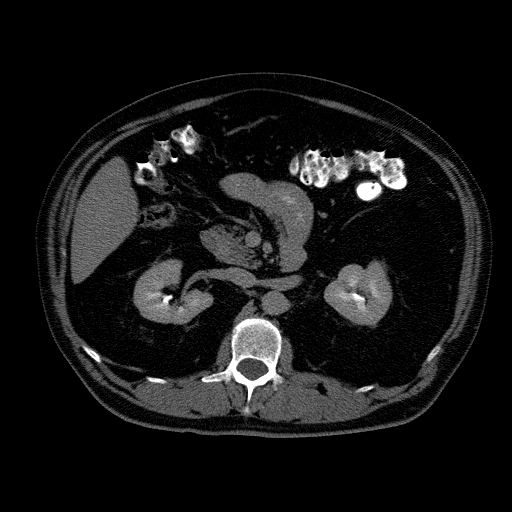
TECHNIQUE: Contrast-enhanced CT (delayed phase), axial slice, soft-tissue window.
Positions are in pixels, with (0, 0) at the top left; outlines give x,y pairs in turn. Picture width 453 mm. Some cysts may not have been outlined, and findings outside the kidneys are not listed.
FINDINGS:
1. The right kidney is seen (72 mm in long axis); outline (169,259,181,262,180,280,173,288,165,286,162,289,164,293,173,296,170,302,179,301,187,281,189,284,187,291,196,289,208,292,213,298,213,303,184,324,163,323,143,317,133,302,134,289,140,276,153,264).
2. The left kidney is seen (62 × 58 mm); outline (372,261,380,262,384,265,391,287,391,302,376,324,353,324,325,302,325,288,348,264,357,264,364,269).